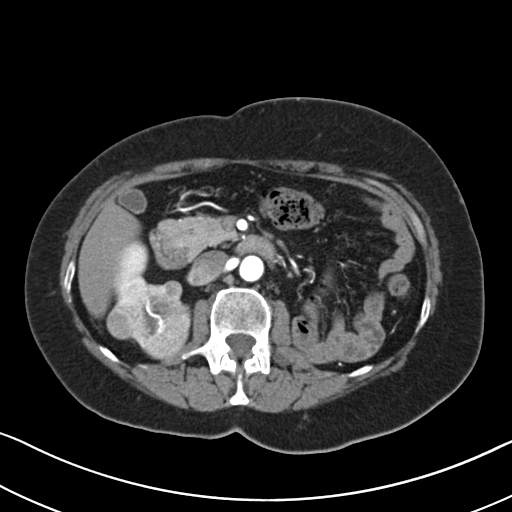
Axial slice of a contrast-enhanced CT (arterial phase), soft-tissue window.
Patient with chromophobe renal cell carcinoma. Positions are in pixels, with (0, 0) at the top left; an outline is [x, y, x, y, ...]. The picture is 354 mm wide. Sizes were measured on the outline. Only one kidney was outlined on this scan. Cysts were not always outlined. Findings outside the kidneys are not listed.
- Right kidney (part 1 of 2): outline [139, 333, 143, 333, 144, 336, 143, 349, 149, 355, 142, 350, 138, 343, 130, 338]
- Right kidney (part 2 of 2): outline [137, 241, 143, 243, 148, 250, 148, 261, 143, 273, 146, 282, 162, 284, 174, 281, 179, 283, 181, 288, 180, 300, 182, 303, 170, 306, 164, 316, 156, 319, 152, 327, 141, 318, 136, 309, 131, 307, 119, 305, 112, 309, 116, 301, 115, 279, 121, 252, 127, 245]